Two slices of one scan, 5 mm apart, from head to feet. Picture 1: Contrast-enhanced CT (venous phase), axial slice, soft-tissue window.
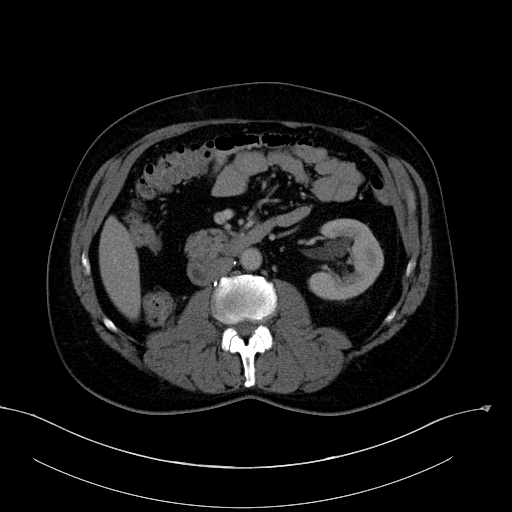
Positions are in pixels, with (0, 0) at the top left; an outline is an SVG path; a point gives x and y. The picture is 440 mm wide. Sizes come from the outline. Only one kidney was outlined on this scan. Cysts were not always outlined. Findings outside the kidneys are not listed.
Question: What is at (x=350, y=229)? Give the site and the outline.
Answer: Left kidney, 75 × 63 mm; outline M335 219L357 220L366 224L380 246L383 262L380 272L373 284L351 298L340 300L319 297L310 290L308 284L313 272L320 270L321 266L326 265L340 276L343 271H353L354 267L349 261L350 254L347 252L332 258L317 257V249L324 247L327 240L320 239L319 230L323 224Z.
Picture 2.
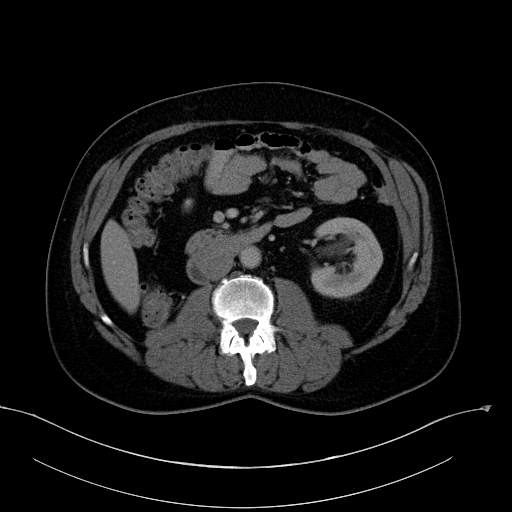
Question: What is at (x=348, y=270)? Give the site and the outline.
Answer: Left kidney, 72 mm in long axis; outline M336 217H348L364 223L372 230L382 253V263L372 281L363 290L345 298H333L314 290L311 280L313 264L336 266L340 263L350 264L353 261L354 256L350 251L340 255L320 256L317 251L318 248L341 240L339 234L333 239H318L314 234L319 224Z.